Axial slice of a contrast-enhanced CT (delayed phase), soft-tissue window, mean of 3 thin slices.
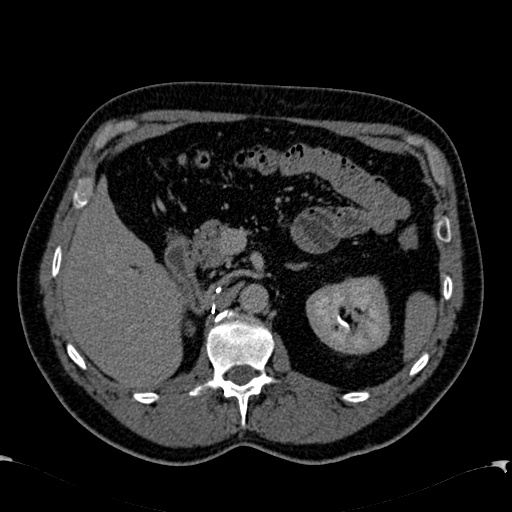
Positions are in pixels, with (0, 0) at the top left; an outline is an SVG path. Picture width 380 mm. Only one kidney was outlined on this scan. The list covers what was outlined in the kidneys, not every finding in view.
The left kidney is seen (6.7 × 6.4 cm); outline M375 276L384 290L388 305L390 327L385 344L364 354H344L331 349L320 341L309 323L305 307L308 296L325 285L340 283L350 277Z.